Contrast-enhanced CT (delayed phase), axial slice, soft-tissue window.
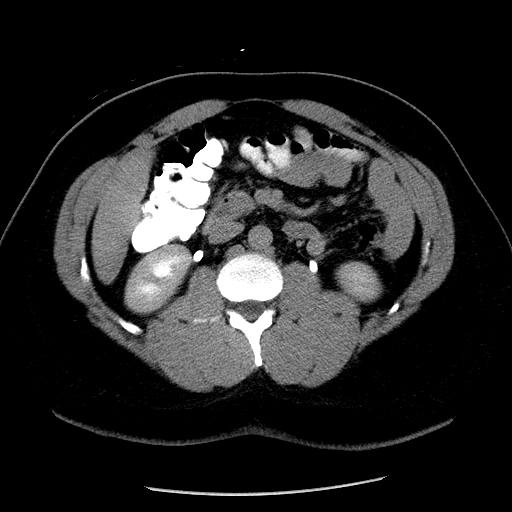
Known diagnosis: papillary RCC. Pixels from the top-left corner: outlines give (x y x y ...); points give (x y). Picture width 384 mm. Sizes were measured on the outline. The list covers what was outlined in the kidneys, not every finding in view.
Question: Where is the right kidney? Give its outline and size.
Answer: Outline (167 245 184 246 191 255 191 263 171 300 147 314 129 310 124 303 124 292 132 267 141 257), 6.3 × 3.8 cm.
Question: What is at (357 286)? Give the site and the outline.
Answer: Left kidney, 3.9 cm in long axis; outline (348 261 359 261 369 265 376 271 382 285 380 295 370 302 359 302 343 293 337 284 334 273 335 269 340 264).